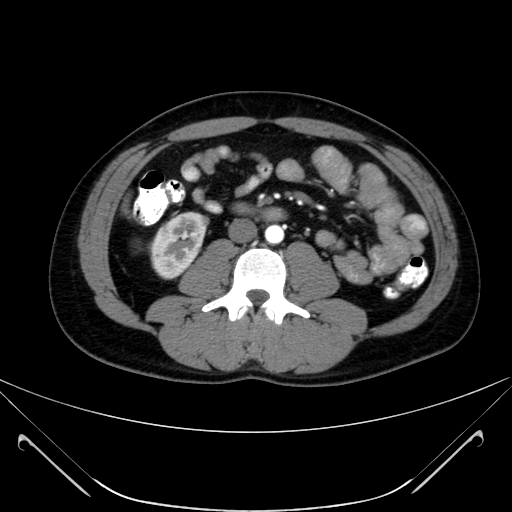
Contrast-enhanced CT (arterial phase), axial slice, soft-tissue window (W 350, L 50), mean of 3 thin slices.
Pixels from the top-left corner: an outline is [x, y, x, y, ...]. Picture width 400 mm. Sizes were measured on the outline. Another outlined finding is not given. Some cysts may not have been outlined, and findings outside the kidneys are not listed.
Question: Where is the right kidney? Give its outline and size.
Answer: Outline [184, 212, 202, 214, 201, 222, 206, 227, 201, 248, 180, 275, 165, 278, 158, 275, 152, 266, 149, 248, 158, 228], 5.9 cm in long axis.